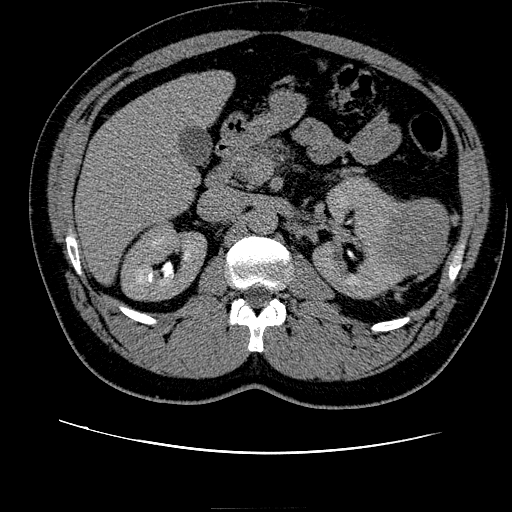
Picture 1: Axial slice of a delayed-phase CT, soft-tissue window (W 300, L 70), mean of 5 thin slices.
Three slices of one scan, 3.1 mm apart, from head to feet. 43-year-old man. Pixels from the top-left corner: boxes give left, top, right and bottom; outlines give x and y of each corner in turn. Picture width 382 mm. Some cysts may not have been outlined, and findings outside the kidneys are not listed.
FINDINGS:
1. Right kidney: 74 × 52 mm, about 95 HU; <outline>170 223 177 232 194 231 204 235 207 245 203 262 194 279 183 291 170 299 160 301 139 301 125 294 121 282 122 267 130 249 145 232 156 226</outline>.
2. Left kidney (part 1 of 2): 12 × 6 mm; <box>347 249 358 260</box>.
3. Left kidney (part 2 of 2): averaging 80 HU; <outline>354 177 366 179 374 190 372 198 375 199 376 208 371 209 374 216 372 228 374 234 370 242 371 254 377 263 393 269 403 277 384 293 369 299 353 299 336 291 320 275 312 260 315 246 330 239 333 235 323 228 322 222 324 216 327 219 331 216 326 202 328 192 339 182</outline>.
4. A tumor in the left kidney is seen (81 × 65 mm, about 60 HU); <outline>371 183 400 202 428 198 443 205 448 217 447 249 433 271 404 276 373 258 370 242 375 234 375 216 372 210 376 208 373 197 375 189</outline>.
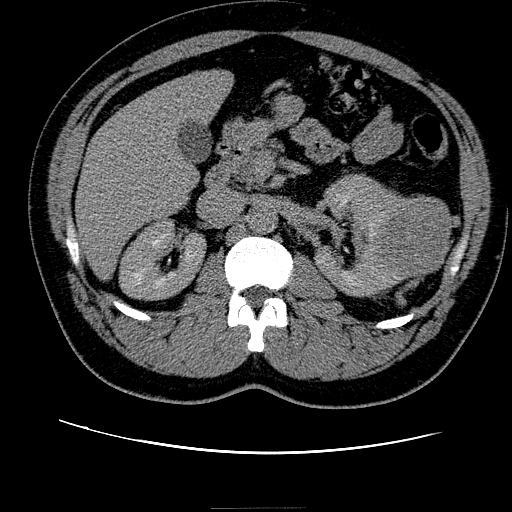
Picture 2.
FINDINGS:
1. The right kidney is seen (74 × 54 mm, averaging 85 HU); <outline>170 219 177 228 195 231 204 236 206 247 200 267 191 282 178 294 164 299 147 301 132 298 123 292 119 281 121 259 128 246 146 226</outline>.
2. Left kidney: <outline>349 174 363 174 369 177 363 191 356 197 359 200 353 206 357 219 365 222 367 227 363 257 379 273 400 281 370 297 351 296 339 291 319 271 314 257 317 245 329 243 333 238 330 230 321 225 320 203 323 193 330 183</outline>.
3. Tumor in the left kidney: 85 × 73 mm, about 65 HU; <outline>370 178 403 196 424 194 445 203 453 226 449 248 437 269 423 276 400 280 379 273 365 260 364 251 368 240 368 227 365 222 357 219 353 206 359 200 357 197</outline>.
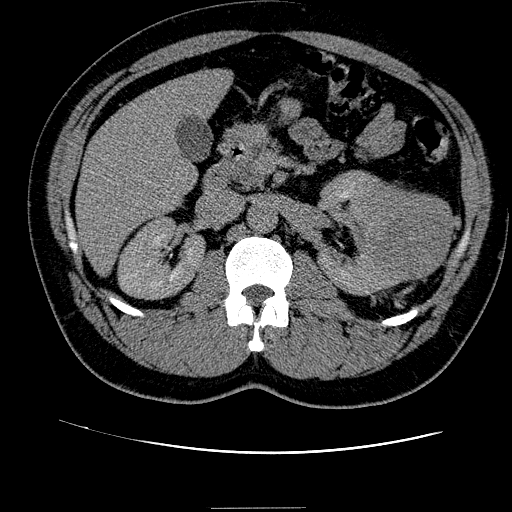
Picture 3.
FINDINGS:
1. Right kidney: 72 × 56 mm, mean 85 HU; <outline>160 217 169 217 176 224 187 226 203 237 205 248 200 265 190 281 176 294 162 299 146 300 130 296 121 289 118 280 120 256 128 242 148 222</outline>.
2. The left kidney is seen (about 75 HU); <outline>351 170 365 173 364 179 352 195 349 204 356 223 355 235 363 264 380 278 397 283 387 289 364 296 353 295 340 289 325 275 317 261 318 249 322 240 339 247 334 238 339 229 336 223 332 227 323 227 321 225 321 214 318 207 320 192 325 183 339 174</outline>.
3. A tumor in the left kidney is seen (91 mm in long axis, mean 60 HU); <outline>366 173 406 190 433 193 447 201 453 215 457 218 458 223 443 262 425 279 395 282 379 277 363 264 355 235 357 223 350 204</outline>.
IMPRESSION: Pathology of the tumor in the left kidney: clear cell RCC.